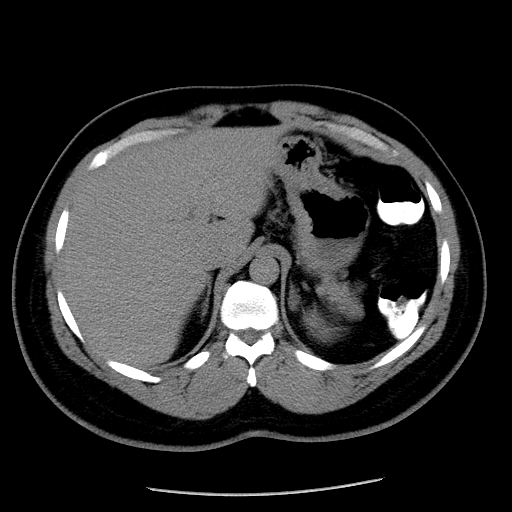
Picture 1: Axial slice of a delayed-phase CT, soft-tissue window.
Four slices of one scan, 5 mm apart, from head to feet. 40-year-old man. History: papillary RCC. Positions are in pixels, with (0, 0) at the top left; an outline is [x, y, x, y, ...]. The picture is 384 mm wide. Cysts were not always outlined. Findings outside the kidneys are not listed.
FINDINGS: The left kidney is seen; outline [314, 307, 317, 308, 329, 321, 344, 328, 341, 335, 335, 340, 326, 343, 314, 339, 303, 325, 302, 315, 306, 309].
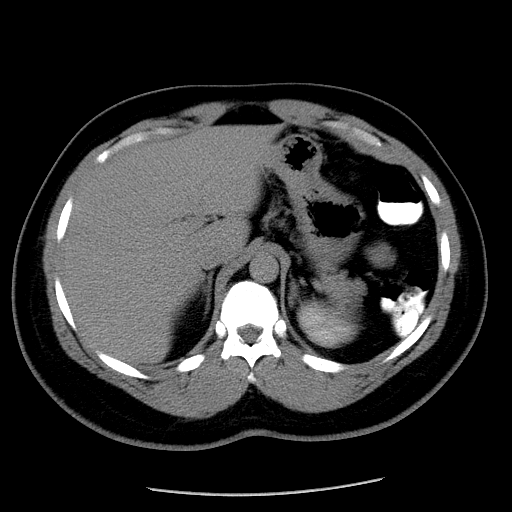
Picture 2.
FINDINGS: The left kidney is seen (50 × 32 mm); outline [317, 299, 342, 307, 360, 327, 354, 339, 332, 348, 320, 346, 311, 342, 300, 328, 297, 309, 303, 301].
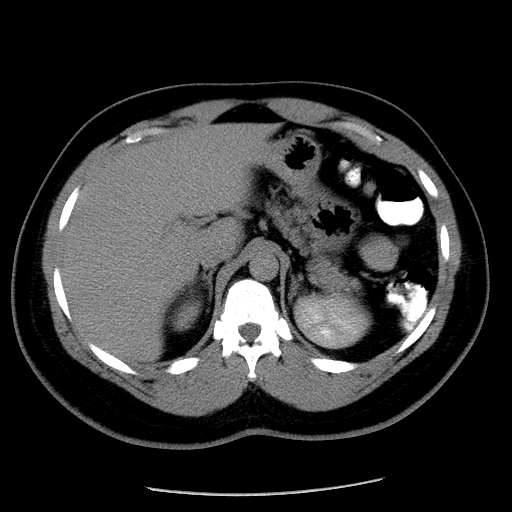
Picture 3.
FINDINGS:
1. The picture shows the right kidney, 30 mm in long axis; outline [187, 298, 195, 298, 200, 300, 201, 310, 192, 327, 182, 331, 173, 330, 170, 319, 176, 306].
2. The left kidney is seen (61 mm in long axis); outline [312, 292, 338, 293, 360, 301, 370, 313, 372, 322, 367, 332, 354, 344, 331, 349, 311, 342, 300, 332, 294, 319, 293, 305, 299, 296].
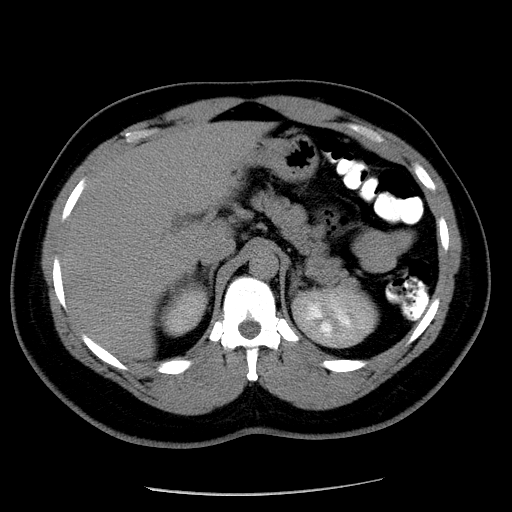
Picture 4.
FINDINGS:
1. The right kidney is seen (45 mm in long axis); outline [184, 287, 203, 287, 207, 292, 208, 301, 198, 325, 176, 337, 163, 333, 159, 321, 160, 310, 172, 291].
2. Outer part of the mass in the upper pole of the right kidney: 11 × 7 mm; outline [186, 280, 191, 280, 197, 283, 198, 287, 194, 288, 186, 288, 184, 285].
3. Left kidney: 68 × 48 mm; outline [339, 285, 360, 289, 376, 305, 378, 323, 373, 332, 352, 346, 333, 348, 316, 343, 298, 329, 293, 319, 290, 305, 298, 290].